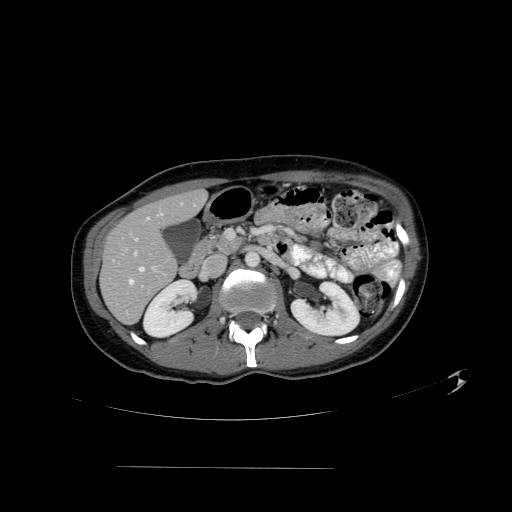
Contrast-enhanced CT (venous phase), axial slice, soft-tissue window (W 400, L 90).
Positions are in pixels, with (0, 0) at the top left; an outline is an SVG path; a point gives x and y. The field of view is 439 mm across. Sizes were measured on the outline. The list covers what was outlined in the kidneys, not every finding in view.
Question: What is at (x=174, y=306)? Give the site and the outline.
Answer: Right kidney, 5.9 × 3.9 cm; outline M179 279L191 281L197 289V299L191 324L163 338L153 337L144 331V313L152 298Z.
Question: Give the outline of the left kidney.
Answer: Outline M326 281L336 283L352 301L359 313V322L345 334H319L307 329L293 317L290 304L300 297L311 306L325 310L331 302L318 290L319 285Z, 6.2 cm in long axis, mean 210 HU.